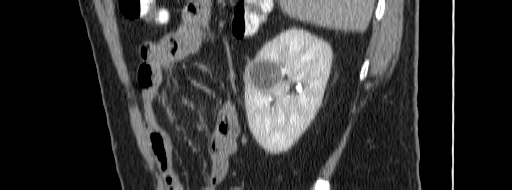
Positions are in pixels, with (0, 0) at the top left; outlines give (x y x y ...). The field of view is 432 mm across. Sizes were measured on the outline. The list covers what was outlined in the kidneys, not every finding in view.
| Finding | Details | Position |
|---|---|---|
| Tumor in the middle part of the left kidney | 3.4 × 3.1 cm, about 50 HU | outline (252 59 272 59 279 63 281 66 283 75 282 79 268 94 260 94 251 88 244 79 244 68 247 62) |
| Left kidney | 11.0 × 6.8 cm, mean 150 HU | outline (297 27 328 42 332 54 330 73 322 103 307 130 283 153 268 153 253 139 248 127 244 108 244 81 262 95 269 94 281 82 284 75 279 63 271 58 254 57 265 42 283 30) |
The tumor in the middle part of the left kidney proved to be clear cell RCC.
Sagittal reformat of a contrast-enhanced CT (delayed phase), soft-tissue window (W 400, L 50).